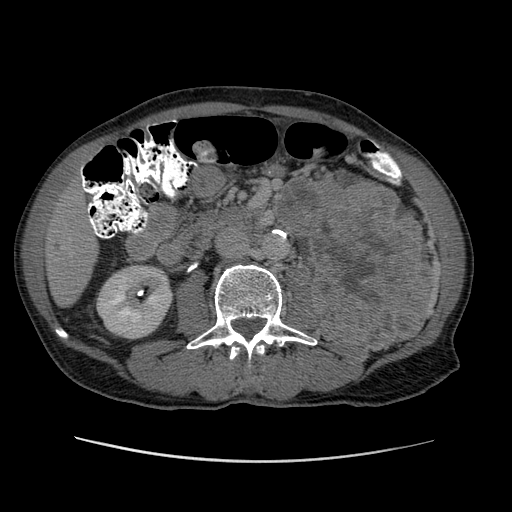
Picture 1: Contrast-enhanced CT (delayed phase), axial slice, soft-tissue window (W 450, L 110).
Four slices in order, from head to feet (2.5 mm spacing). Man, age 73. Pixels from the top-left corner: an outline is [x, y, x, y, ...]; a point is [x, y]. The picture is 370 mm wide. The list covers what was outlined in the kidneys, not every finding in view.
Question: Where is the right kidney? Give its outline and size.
Answer: Outline [134, 265, 159, 268, 168, 278, 172, 297, 158, 327, 137, 338, 122, 337, 107, 329, 97, 309, 97, 298, 105, 280, 117, 271], 59 mm in long axis.
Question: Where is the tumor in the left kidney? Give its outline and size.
Answer: Outline [318, 170, 344, 175, 350, 180, 365, 178, 392, 189, 405, 207, 415, 213, 422, 226, 430, 262, 437, 272, 437, 288, 431, 313, 414, 337, 397, 341, 386, 349, 373, 350, 326, 337, 311, 306, 309, 285, 311, 272, 295, 238, 277, 221, 273, 209, 275, 194, 291, 177, 311, 176], 145 × 100 mm.
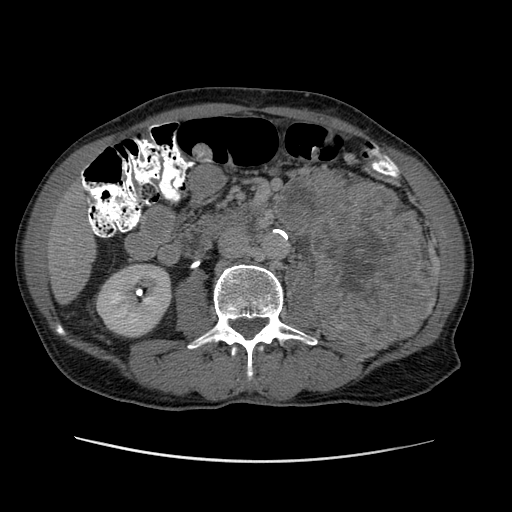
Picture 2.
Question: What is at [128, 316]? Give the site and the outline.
Answer: Right kidney, 59 mm in long axis; outline [127, 266, 158, 266, 168, 275, 171, 293, 169, 304, 159, 322, 148, 332, 136, 337, 123, 336, 109, 330, 97, 309, 97, 297, 105, 280].
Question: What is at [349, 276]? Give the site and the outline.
Answer: Tumor in the left kidney, 144 mm in long axis; outline [314, 167, 325, 167, 343, 173, 353, 181, 364, 178, 384, 185, 416, 211, 429, 261, 437, 271, 437, 282, 432, 310, 414, 335, 379, 350, 363, 344, 349, 344, 326, 336, 321, 326, 319, 314, 312, 305, 310, 266, 298, 249, 295, 237, 277, 219, 274, 211, 274, 197, 286, 182, 296, 176, 308, 173].
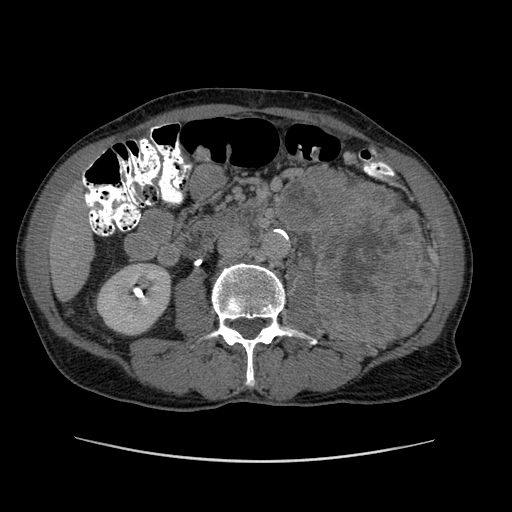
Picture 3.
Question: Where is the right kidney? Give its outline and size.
Answer: Outline [157, 265, 168, 272, 170, 279, 169, 301, 157, 322, 136, 335, 122, 334, 108, 327, 97, 308, 98, 294, 103, 284, 126, 266], 59 mm in long axis.
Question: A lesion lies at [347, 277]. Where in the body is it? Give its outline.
Answer: Tumor in the left kidney, 142 × 100 mm; outline [325, 165, 344, 171, 354, 181, 364, 180, 383, 185, 398, 194, 418, 214, 424, 246, 436, 270, 435, 300, 427, 319, 414, 333, 385, 347, 368, 346, 357, 341, 329, 336, 313, 304, 311, 267, 298, 248, 296, 235, 283, 227, 276, 215, 275, 196, 286, 183, 312, 166].
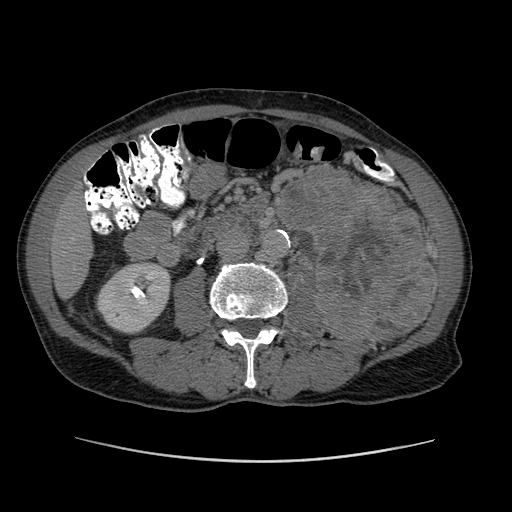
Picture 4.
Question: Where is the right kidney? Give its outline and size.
Answer: Outline [154, 263, 167, 270, 170, 281, 168, 299, 161, 312, 151, 323, 135, 333, 122, 332, 110, 327, 97, 306, 103, 285, 127, 265], 58 × 45 mm.
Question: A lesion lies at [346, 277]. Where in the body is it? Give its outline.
Answer: Tumor in the left kidney, 141 mm in long axis; outline [326, 163, 344, 168, 357, 181, 383, 186, 399, 193, 408, 207, 418, 214, 435, 268, 436, 285, 426, 319, 405, 335, 388, 341, 352, 340, 333, 336, 323, 323, 320, 313, 314, 305, 311, 266, 299, 249, 295, 232, 280, 223, 275, 198, 283, 186, 309, 166].
The tumor in the left kidney proved to be clear cell RCC.